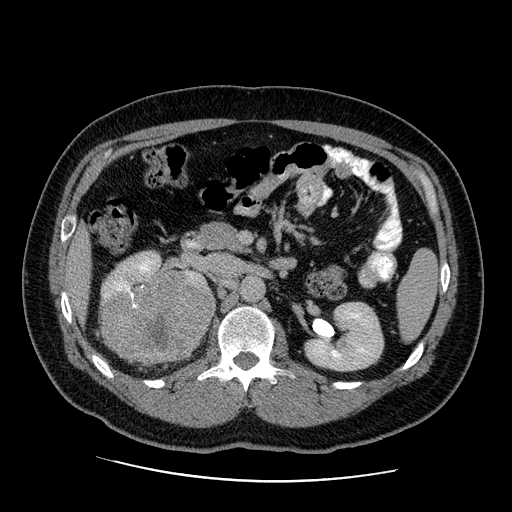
Picture 1: Contrast-enhanced CT (delayed phase), axial slice, soft-tissue window.
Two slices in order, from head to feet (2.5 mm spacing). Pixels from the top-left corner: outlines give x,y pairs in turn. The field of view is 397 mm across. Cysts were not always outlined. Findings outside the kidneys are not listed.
- Right kidney: outline (146,250,159,252,163,261,171,259,180,267,191,269,205,279,197,274,178,268,163,269,147,280,117,291,101,300,102,282,115,264,136,252)
- Region outlined for the mass in the right kidney: outline (163,270,182,271,203,277,215,299,215,310,202,339,189,358,145,366,128,362,104,344,99,309,101,302,109,295,147,281)
- Left kidney: 64 × 52 mm; outline (361,302,369,306,377,317,383,338,383,349,377,362,363,369,346,371,325,369,311,364,305,354,304,344,312,337,313,327,323,319,331,321,332,312,343,303)
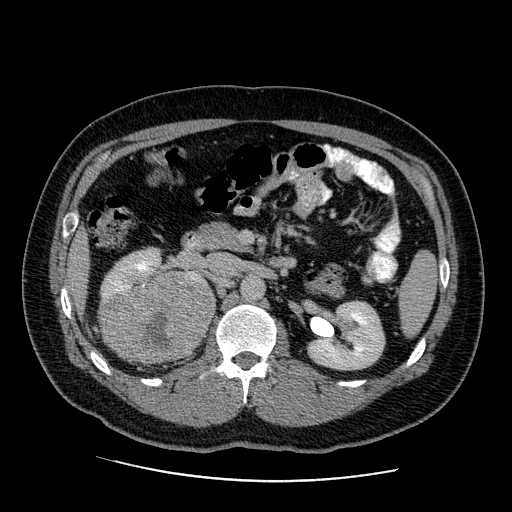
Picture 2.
- Right kidney: outline (153,246,162,249,163,262,167,256,172,256,183,268,194,271,160,271,101,300,102,281,114,262,144,247)
- Region outlined for the mass in the right kidney: outline (176,270,200,274,212,290,215,310,205,336,191,356,143,365,122,359,104,343,97,316,100,302,104,298,161,272)
- Left kidney: 63 × 52 mm; outline (361,301,376,311,385,343,375,363,363,369,343,370,317,364,311,359,307,348,309,342,315,338,314,332,340,304)
The mass in the right kidney proved to be renal cell carcinoma of the clear cell type.